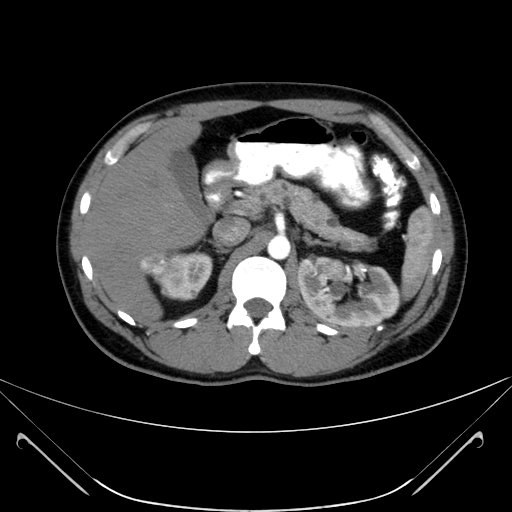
Axial slice of a contrast-enhanced CT (arterial phase), soft-tissue window (W 350, L 50), mean of 3 thin slices.
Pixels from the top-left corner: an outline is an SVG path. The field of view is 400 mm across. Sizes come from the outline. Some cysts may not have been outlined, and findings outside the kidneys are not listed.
The picture shows a tumor in the upper pole of the right kidney, 2.6 × 2.1 cm, about 90 HU; outline M150 252H163L169 255L170 257V267L167 272L156 278L148 275L140 268L139 262L141 258Z. The right kidney is seen (4.8 × 3.7 cm, mean 100 HU); outline M203 252L211 257V273L198 294L194 290H190L193 299H172L160 293L155 279L170 269V255Z. The picture shows the left kidney, 8.4 cm in long axis; outline M322 256L349 266L354 261L381 267L396 285L398 304L395 313L369 326H345L322 320L309 310L302 298L298 279L301 261L306 258L314 265L318 257Z.
The tumor in the upper pole of the right kidney proved to be clear cell RCC.